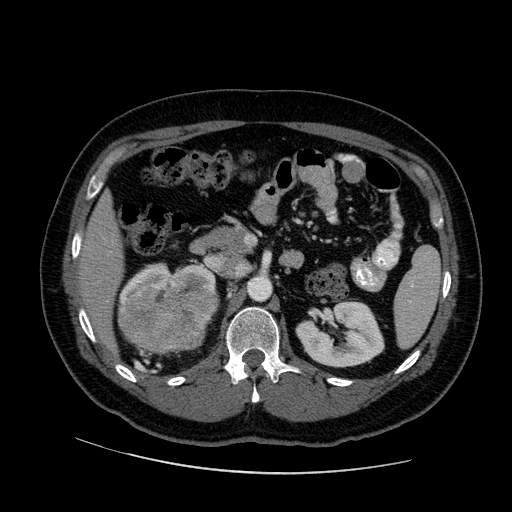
Picture 1: Axial slice of a contrast-enhanced CT, soft-tissue window (W 450, L 110).
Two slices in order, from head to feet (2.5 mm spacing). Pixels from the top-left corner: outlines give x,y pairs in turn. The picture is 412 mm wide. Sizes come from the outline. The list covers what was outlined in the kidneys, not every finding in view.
[{"finding": "right kidney", "outline": "(163,262,172,272,186,265,200,265,212,271,215,278,216,292,201,284,189,284,185,277,176,275,167,284,145,285,123,304,119,304,119,294,125,283,148,264)"}, {"finding": "region outlined for the mass in the right kidney", "outline": "(175,276,185,277,189,284,201,285,216,293,219,300,218,307,206,326,202,343,196,349,163,354,137,348,129,342,118,326,117,310,119,305,124,304,131,295,145,285,167,285)"}, {"finding": "left kidney", "details": "74 × 53 mm", "outline": "(341,302,359,302,370,309,384,345,381,352,368,361,347,366,332,366,319,363,310,358,296,335,295,328,299,323,311,321,320,331,330,336,336,345,344,341,345,334,349,330,336,320,334,308)"}]
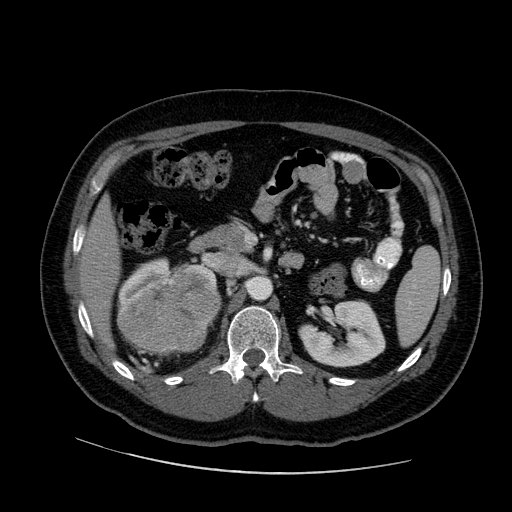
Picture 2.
[{"finding": "right kidney (part 1 of 2)", "outline": "(166,257,172,268,171,276,158,283,143,287,124,306,119,306,119,288,131,272,145,262)"}, {"finding": "right kidney (part 2 of 2)", "outline": "(186,264,198,264,211,269,215,276,217,290,195,278,193,273,186,268)"}, {"finding": "region outlined for the mass in the right kidney", "outline": "(185,265,195,278,217,291,221,302,220,308,208,327,204,343,193,351,176,351,165,355,146,352,125,341,117,326,118,307,129,302,144,287,169,278,173,268)"}, {"finding": "left kidney", "details": "72 mm in long axis", "outline": "(346,301,360,301,368,304,376,317,385,344,382,351,366,362,348,366,321,363,309,355,298,335,298,328,301,324,308,323,313,325,318,330,332,336,335,344,344,343,350,329,336,320,336,305)"}]
Pathology of the mass in the right kidney: clear cell renal cell carcinoma.